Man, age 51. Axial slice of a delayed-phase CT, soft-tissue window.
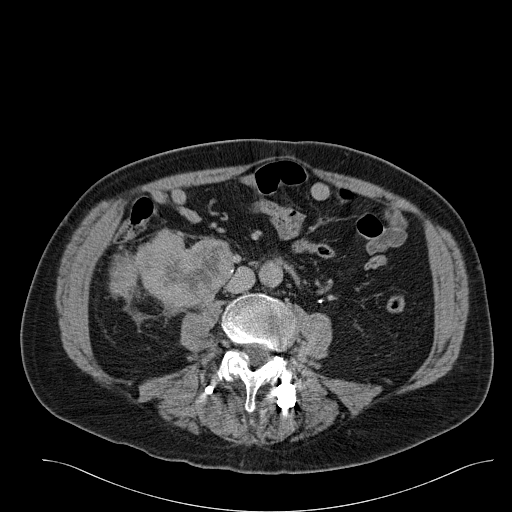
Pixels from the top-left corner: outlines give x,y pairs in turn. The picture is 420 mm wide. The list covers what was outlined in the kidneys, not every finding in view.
- Tumor in the right kidney: 106 × 68 mm; outline (166,229,181,236,186,249,205,237,228,242,233,256,233,269,229,279,220,287,211,302,200,308,183,308,168,314,158,300,146,293,139,279,136,282,137,292,127,300,122,295,112,296,109,287,111,280,109,270,113,255,124,251,133,255,139,246,152,239,159,230)
Pathology of the tumor in the right kidney: renal cell carcinoma of the clear cell type.